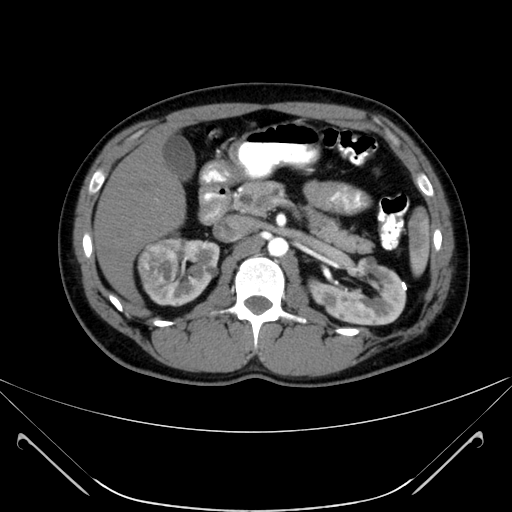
Picture 1: Contrast-enhanced CT (arterial phase), axial slice, soft-tissue window (W 350, L 50), mean of 3 thin slices.
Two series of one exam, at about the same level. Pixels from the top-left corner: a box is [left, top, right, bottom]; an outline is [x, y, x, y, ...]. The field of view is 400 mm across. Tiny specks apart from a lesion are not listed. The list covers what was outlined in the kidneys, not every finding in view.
| Finding | Details | Position |
|---|---|---|
| Mass in the upper pole of the right kidney | 36 mm in long axis, about 75 HU | outline [162, 243, 171, 247, 176, 253, 178, 259, 177, 273, 175, 278, 166, 284, 156, 286, 145, 284, 141, 281, 138, 272, 138, 256, 148, 245] |
| Cyst in the upper pole of the right kidney (no. 1) | 8 mm in long axis | box [171, 231, 179, 238] |
| Right kidney | – | outline [180, 237, 215, 243, 219, 249, 217, 268, 211, 265, 205, 267, 205, 272, 212, 277, 196, 299, 176, 306, 163, 305, 146, 294, 142, 282, 156, 286, 166, 285, 175, 278, 179, 270, 176, 252, 158, 241] |
| Cyst in the upper pole of the right kidney (no. 2) | 11 × 7 mm, mean 15 HU | outline [208, 266, 215, 267, 218, 269, 218, 273, 216, 275, 210, 275, 205, 272, 205, 268] |
| Left kidney | – | outline [365, 258, 367, 265, 375, 263, 396, 273, 405, 285, 405, 301, 396, 319, 390, 323, 349, 323, 329, 314, 323, 305, 313, 299, 308, 287, 309, 280, 315, 279, 327, 283, 329, 279, 337, 280, 349, 289, 359, 288, 364, 295, 372, 298, 378, 294, 368, 281, 373, 278, 373, 275, 352, 275, 358, 262] |
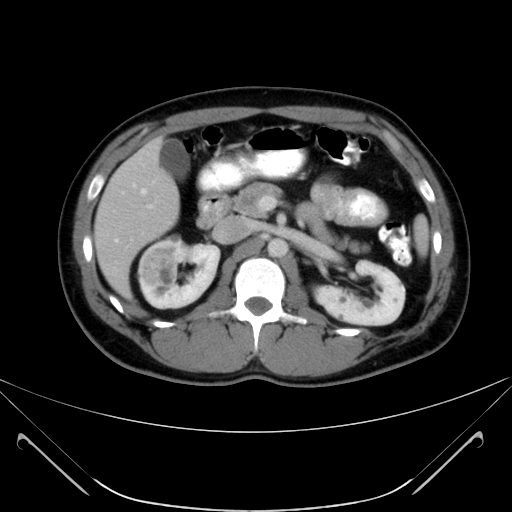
Picture 2: Venous-phase CT, axial slice, soft-tissue window (W 360, L 60).
| Finding | Details | Position |
|---|---|---|
| Mass in the upper pole of the right kidney | 33 × 33 mm, about 95 HU | outline [156, 249, 161, 249, 173, 254, 178, 266, 178, 273, 175, 283, 165, 290, 147, 285, 138, 276, 139, 264, 142, 257, 146, 252] |
| Right kidney | – | outline [169, 236, 175, 241, 180, 236, 189, 245, 209, 243, 218, 246, 220, 257, 216, 274, 198, 299, 180, 308, 160, 309, 144, 298, 137, 270, 139, 259, 147, 247] |
| Outer part of the left renal cyst | 5 × 4 mm | box [340, 297, 345, 301] |
| Left kidney | 74 mm in long axis | outline [365, 259, 393, 271, 404, 286, 405, 298, 399, 315, 392, 323, 357, 325, 342, 322, 344, 317, 341, 313, 336, 319, 328, 315, 314, 300, 312, 286, 335, 281, 340, 285, 357, 290, 360, 296, 372, 299, 371, 277, 357, 280, 344, 278, 347, 277, 347, 270, 353, 269, 357, 260] |
Mean attenuation of the mass in the upper pole of the right kidney: 75 HU on picture 1 (arterial phase) and 95 HU on picture 2 (venous phase).
Tissue diagnosis of the mass in the upper pole of the right kidney: clear cell RCC.